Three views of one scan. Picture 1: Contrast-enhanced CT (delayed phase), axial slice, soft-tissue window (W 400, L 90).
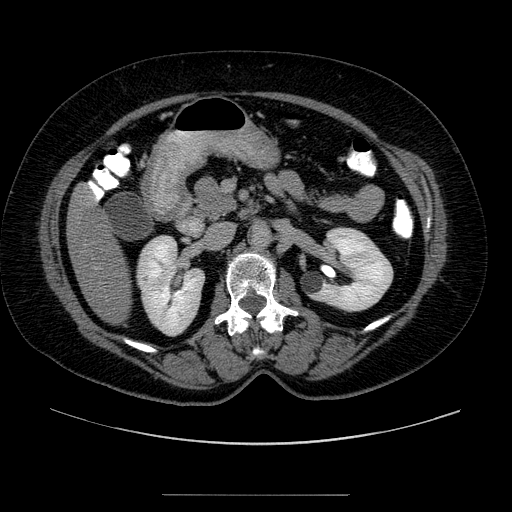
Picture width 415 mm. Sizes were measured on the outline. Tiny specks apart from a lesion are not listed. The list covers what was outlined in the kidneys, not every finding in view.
The right kidney is seen (8.3 × 5.5 cm). The picture shows a left renal cyst, 1.9 × 1.8 cm, mean 5 HU. The left kidney is seen (7.4 × 7.0 cm).
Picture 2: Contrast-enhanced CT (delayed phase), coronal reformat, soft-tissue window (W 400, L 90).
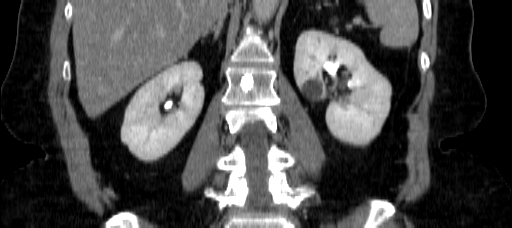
The right kidney is seen (9.3 × 5.3 cm, about 170 HU). Left renal cyst: 2.0 × 1.8 cm, averaging 15 HU. Left kidney: 10.6 cm in long axis.
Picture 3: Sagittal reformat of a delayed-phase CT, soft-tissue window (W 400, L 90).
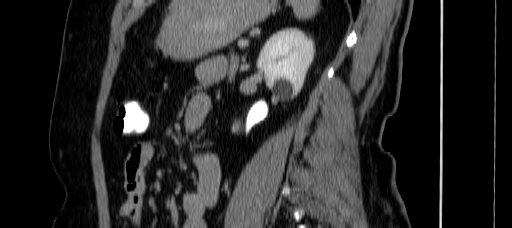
The left kidney (part 1 of 3) is seen (1.0 × 0.7 cm). The picture shows the left kidney (part 2 of 3), 0.6 × 0.5 cm. The picture shows the left kidney (part 3 of 3), 5.7 × 4.8 cm, mean 175 HU. A left renal cyst is seen (2.1 cm in long axis, averaging 15 HU).
Whole left renal cyst: 1.9 × 1.8 cm across and 2.0 cm from top to bottom; volume about 3.2 mL.